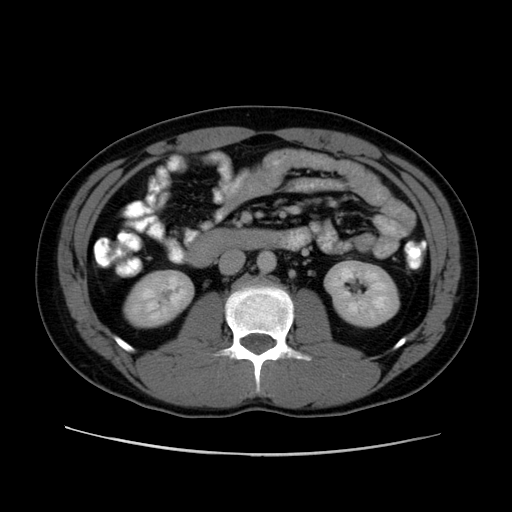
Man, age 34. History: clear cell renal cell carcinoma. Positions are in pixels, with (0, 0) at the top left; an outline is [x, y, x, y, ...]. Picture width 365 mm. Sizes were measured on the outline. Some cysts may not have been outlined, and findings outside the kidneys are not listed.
FINDINGS:
1. The picture shows the right kidney, 55 × 38 mm, mean 160 HU; outline [161, 269, 183, 272, 193, 283, 194, 296, 174, 320, 160, 326, 145, 328, 127, 322, 123, 314, 123, 305, 130, 289, 141, 277].
2. The picture shows the left kidney, 58 × 46 mm, mean 155 HU; outline [345, 260, 378, 265, 387, 271, 397, 287, 400, 303, 396, 314, 374, 327, 362, 327, 345, 322, 333, 307, 324, 287, 327, 270].
Contrast-enhanced CT, axial slice, soft-tissue window (W 450, L 110).